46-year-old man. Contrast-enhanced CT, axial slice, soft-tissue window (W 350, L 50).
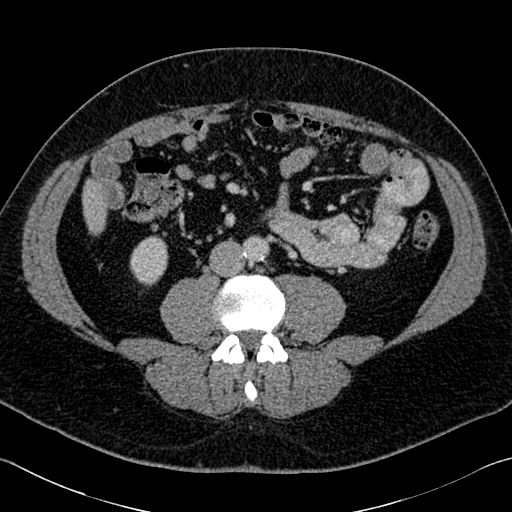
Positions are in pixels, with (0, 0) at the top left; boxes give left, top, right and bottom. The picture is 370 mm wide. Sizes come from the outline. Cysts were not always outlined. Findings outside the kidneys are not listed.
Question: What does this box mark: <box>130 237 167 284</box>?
Answer: Right kidney, 3.5 × 2.6 cm.